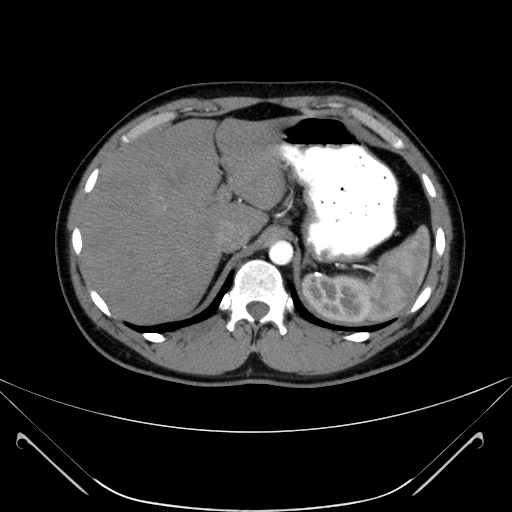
Picture 1: Arterial-phase CT, axial slice, soft-tissue window (W 350, L 50), mean of 3 thin slices.
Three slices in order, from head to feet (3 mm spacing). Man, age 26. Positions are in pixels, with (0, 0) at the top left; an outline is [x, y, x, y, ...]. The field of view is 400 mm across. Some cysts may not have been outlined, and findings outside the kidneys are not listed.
- Left kidney: 6.0 × 4.0 cm; outline [317, 272, 363, 280, 371, 300, 371, 310, 367, 319, 359, 323, 326, 320, 304, 299, 301, 289, 303, 276]
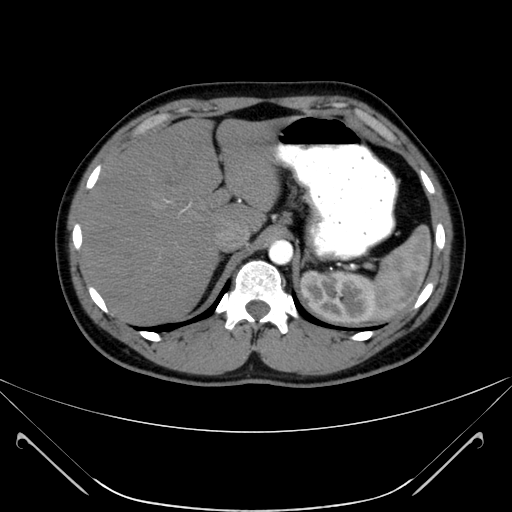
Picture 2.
- Left kidney: 6.5 cm in long axis; outline [311, 270, 320, 273, 343, 271, 368, 277, 372, 282, 375, 297, 372, 318, 355, 324, 325, 321, 309, 310, 303, 299, 301, 276]
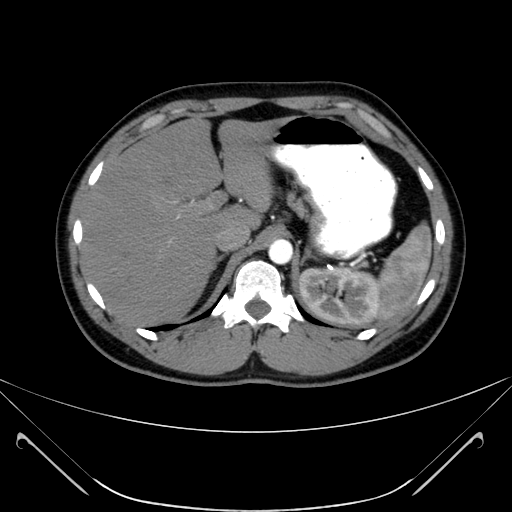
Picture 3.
- Left kidney: 6.8 × 4.8 cm; outline [329, 265, 373, 275, 379, 299, 375, 318, 369, 323, 328, 323, 315, 317, 301, 299, 299, 281, 301, 273, 308, 268]